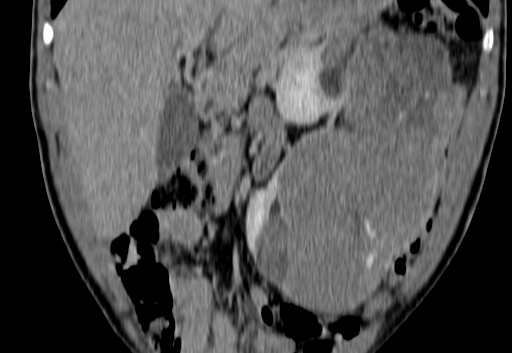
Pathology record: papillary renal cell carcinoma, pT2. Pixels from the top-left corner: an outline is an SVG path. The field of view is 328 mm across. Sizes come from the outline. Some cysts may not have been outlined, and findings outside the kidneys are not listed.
The picture shows the left kidney (part 1 of 2), outline M272 180L274 197L269 204L267 219L256 236L253 255L249 252L245 232L247 203L255 190L265 186Z. Left kidney (part 2 of 2): 5.8 × 3.5 cm; outline M310 42L323 43L320 54V88L327 97L340 98L342 101L341 112L336 118L333 127L315 128L324 124L327 120L323 117L310 126L291 124L280 117L276 108L274 87L287 50Z. The picture shows a left renal mass (part 1 of 2), 1.7 × 1.2 cm; outline M294 30H303L304 33L308 35L311 40L302 46L293 49H289L286 45V36L290 31Z. The picture shows a left renal mass (part 2 of 2), 19.5 cm in long axis; outline M379 22L393 31H411L414 34L437 37L447 49L448 60L452 66L453 85L459 94L461 107L454 136L441 157L443 173L438 195L423 234L405 246L403 250L385 260L379 268L377 286L350 314L324 317L294 302L284 300L278 288L263 280L257 269L254 258L255 244L261 228L268 219L270 204L275 198L273 176L284 155L304 132L311 129L337 127L341 122L342 99L327 97L323 94L321 88V54L324 44L318 42L330 37L335 41L342 42L344 52L348 54L355 36L365 32L369 25Z.
Delayed-phase CT, coronal reformat, soft-tissue window (W 300, L 70).